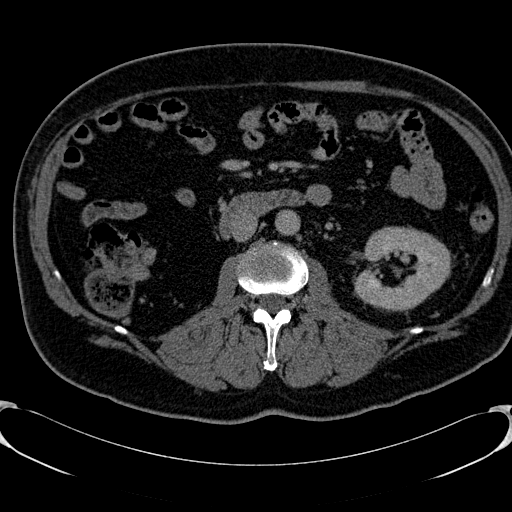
Picture 1: Axial slice of a venous-phase CT, soft-tissue window.
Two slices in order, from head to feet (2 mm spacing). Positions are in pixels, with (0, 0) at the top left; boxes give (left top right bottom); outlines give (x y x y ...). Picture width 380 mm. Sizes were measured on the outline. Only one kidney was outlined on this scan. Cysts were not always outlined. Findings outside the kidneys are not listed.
The left kidney (part 1 of 2) is seen; box (391 266 402 277). The left kidney (part 2 of 2) is seen (77 × 63 mm); outline (387 226 410 227 433 235 450 253 450 274 442 285 421 302 405 310 387 310 363 302 355 293 354 282 357 276 370 264 364 256 368 239 373 231).
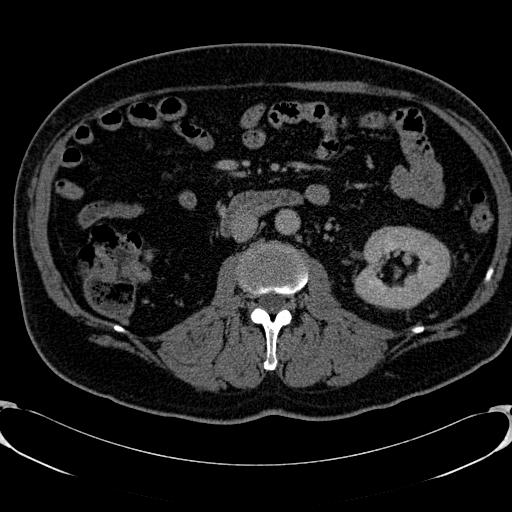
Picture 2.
The picture shows the left kidney, 76 × 63 mm; outline (384 226 409 226 432 234 450 254 449 273 445 280 409 308 377 306 364 300 355 290 354 279 367 265 363 256 365 244 373 231).